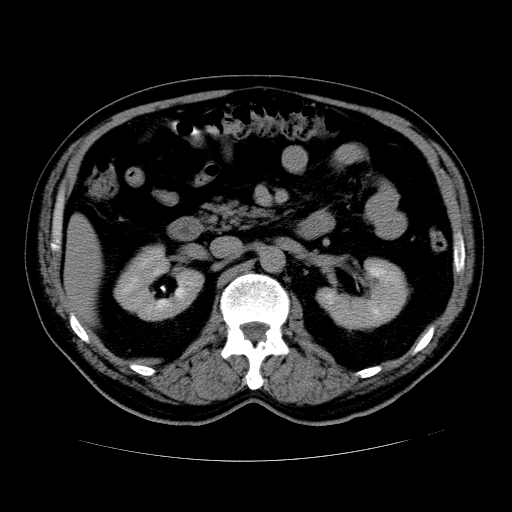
Picture 1: Axial slice of a contrast-enhanced CT (delayed phase), soft-tissue window (W 300, L 70).
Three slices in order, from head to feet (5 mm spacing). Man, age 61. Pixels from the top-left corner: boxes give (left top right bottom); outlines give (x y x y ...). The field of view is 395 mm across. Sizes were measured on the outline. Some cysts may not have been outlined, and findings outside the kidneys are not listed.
[{"finding": "right kidney (part 1 of 2)", "details": "72 mm in long axis, mean 90 HU", "outline": "(160 243 164 246 166 256 176 255 186 262 187 266 200 271 204 280 200 291 183 311 172 318 146 321 123 309 114 298 113 290 123 267 144 246)"}, {"finding": "right kidney (part 2 of 2)", "details": "8 × 5 mm", "box": "(159 285 166 293)"}, {"finding": "left kidney", "details": "74 mm in long axis, about 85 HU", "outline": "(371 257 396 264 404 274 410 289 409 295 395 318 370 330 350 331 337 325 315 297 318 289 330 286 329 279 334 276 342 291 361 296 365 288 360 283 359 290 356 288 350 272 358 266 362 268 365 259)"}]
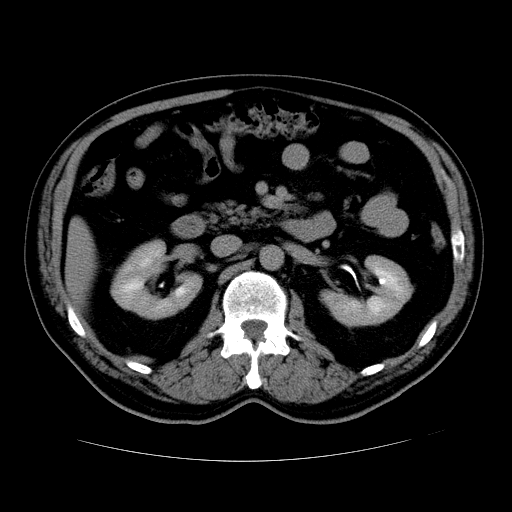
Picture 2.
[{"finding": "right kidney (part 1 of 2)", "outline": "(157 238 164 241 166 254 173 252 186 262 179 271 188 270 201 276 202 283 186 308 174 315 153 320 123 309 111 296 110 289 117 268 129 252)"}, {"finding": "right kidney (part 2 of 2)", "details": "7 × 5 mm", "box": "(158 281 164 288)"}, {"finding": "left kidney (part 1 of 2)", "outline": "(351 269 355 271 360 288 360 290 356 287 354 279 348 271)"}, {"finding": "left kidney (part 2 of 2)", "outline": "(367 256 381 256 399 264 405 271 413 291 394 317 378 325 348 328 333 319 319 299 322 289 330 288 329 283 331 280 338 281 337 287 348 294 355 297 371 295 371 292 363 284 360 268 365 268 364 263)"}]
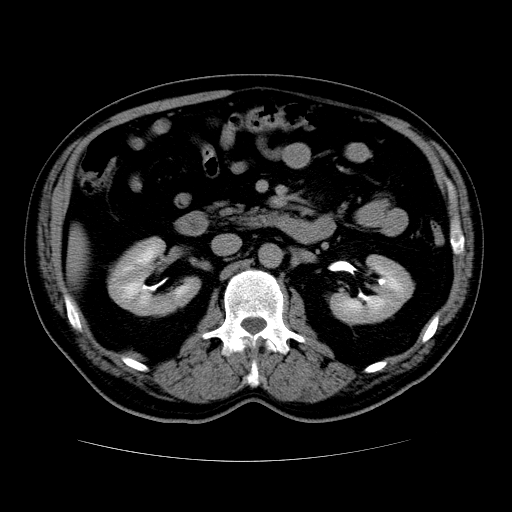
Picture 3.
[{"finding": "right kidney", "details": "72 × 62 mm", "outline": "(152 236 164 241 165 254 172 248 179 257 160 273 151 274 146 280 146 284 152 285 167 277 156 291 162 293 186 276 194 275 200 281 197 293 185 306 158 317 139 316 124 309 109 296 107 287 110 266 133 243)"}, {"finding": "left kidney (part 1 of 2)", "box": "(348 267 357 275)"}, {"finding": "left kidney (part 2 of 2)", "outline": "(368 255 380 255 400 263 409 273 414 289 411 296 392 316 380 322 351 326 332 315 327 296 341 286 338 281 348 286 349 288 346 289 351 296 356 296 360 289 366 295 372 294 365 283 375 283 378 276 373 272 367 276 364 274)"}]